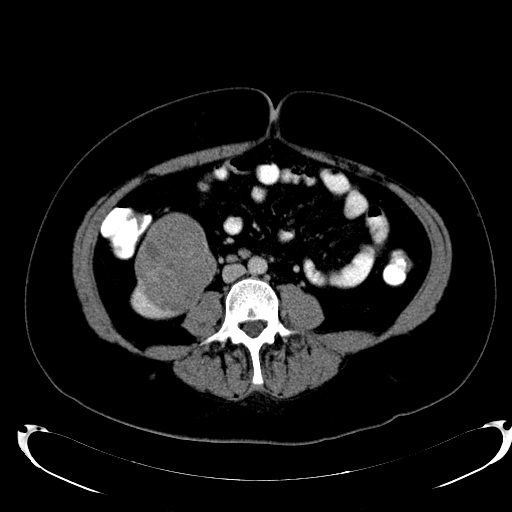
Picture 1: Axial slice of a contrast-enhanced CT, soft-tissue window (W 300, L 70).
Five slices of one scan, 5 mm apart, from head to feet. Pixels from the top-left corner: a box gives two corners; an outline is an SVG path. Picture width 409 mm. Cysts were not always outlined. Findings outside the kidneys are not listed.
The picture shows the right kidney, about 120 HU; outline M137 284L148 302L163 313L176 315L166 318H150L138 314L131 306V293Z. Tumor in the right kidney: 82 mm in long axis, mean 55 HU; outline M175 212L189 216L199 223L204 232L207 248L216 264L215 272L199 300L188 310L179 314L163 312L148 302L141 291L135 272L136 256L150 226L163 216Z.
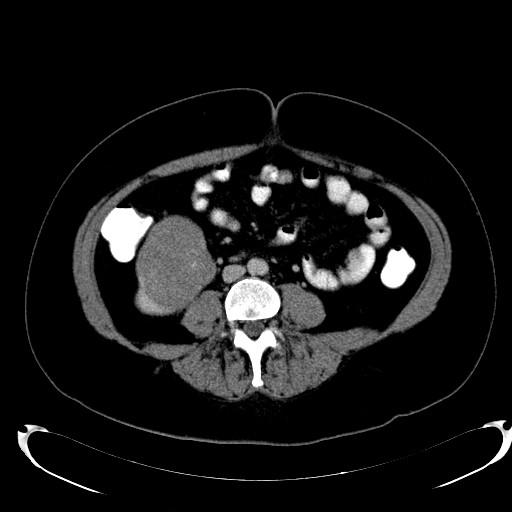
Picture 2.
The right kidney is seen (about 95 HU); outline M139 287L146 299L169 314H147L141 312L135 303V296Z. The picture shows a tumor in the right kidney, 78 × 64 mm, about 55 HU; outline M178 216L199 227L215 271L212 280L195 299L181 310L171 313L163 311L146 299L139 286L136 262L153 224L166 217Z.
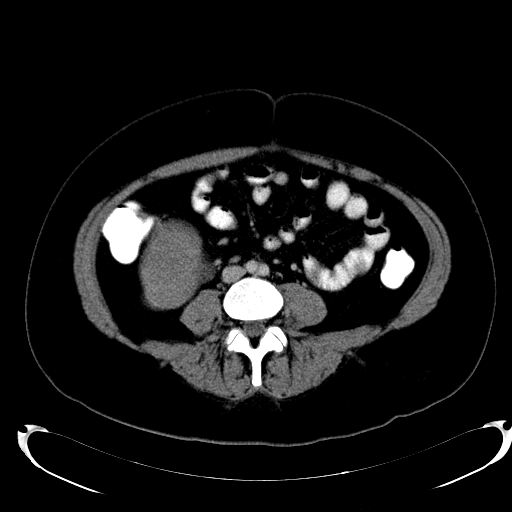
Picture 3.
The right kidney is seen; box x1=146 y1=300 x2=154 y2=307. Tumor in the right kidney: 72 mm in long axis, averaging 45 HU; outline M170 220L186 223L194 228L201 240V253L213 269V274L199 285L190 299L178 306L155 307L145 296L140 275L142 255L157 226Z.
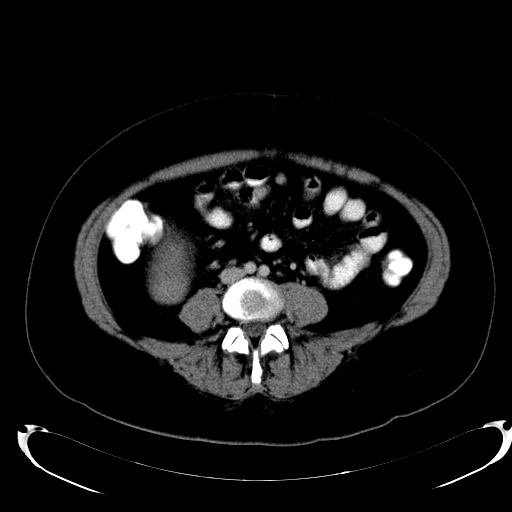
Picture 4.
Tumor in the right kidney: 59 × 36 mm, mean 30 HU; outline M173 231L192 244V277L183 299L174 303H161L153 299L148 290L149 264L158 243Z.
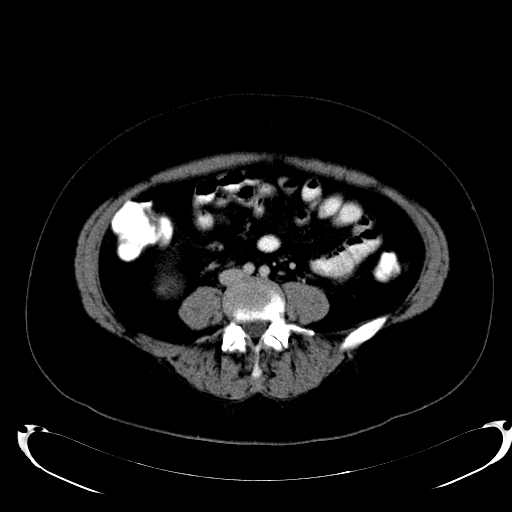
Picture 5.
The outer part of the tumor in the right kidney is seen (20 × 18 mm); outline M163 274L175 277L177 281L180 282L181 285L176 294L166 296L157 292V287Z.
Pathology of the tumor in the right kidney: chromophobe renal cell carcinoma.